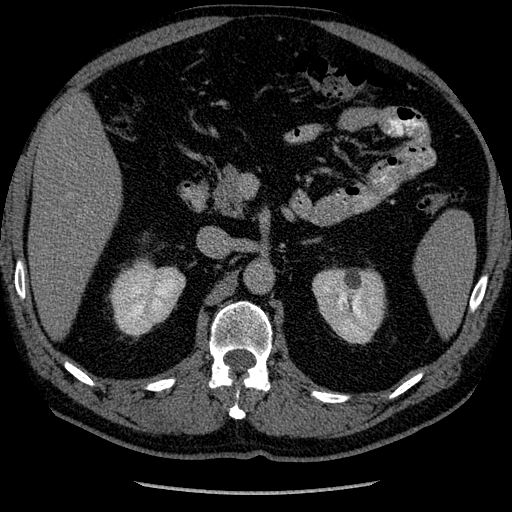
Picture 1: Contrast-enhanced CT (delayed phase), axial slice, soft-tissue window (W 450, L 110).
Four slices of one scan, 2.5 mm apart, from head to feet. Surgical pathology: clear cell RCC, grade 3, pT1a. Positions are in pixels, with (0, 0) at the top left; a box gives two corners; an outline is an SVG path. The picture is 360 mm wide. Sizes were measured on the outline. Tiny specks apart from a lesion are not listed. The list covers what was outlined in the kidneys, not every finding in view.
The edge of the right renal mass is seen (8 × 4 mm); box x1=142 y1=232 x2=148 y2=242. The picture shows the right kidney, 60 × 48 mm, about 165 HU; outline M146 256L158 267H177L185 276L186 283L170 316L139 336L119 331L113 319L108 296L114 278L124 264L130 266L133 259Z. Left kidney: 61 × 51 mm, mean 160 HU; outline M331 268H346L342 281L351 290L362 286L358 269L372 268L381 274L385 288L386 311L370 341L350 343L338 337L325 321L311 290L312 279L316 273Z. The picture shows a cyst in the upper pole of the left kidney, 16 × 13 mm, about 15 HU; outline M351 268H356L358 269L359 276L361 278V286L356 289L348 288L344 284L343 280L344 274L346 270Z.
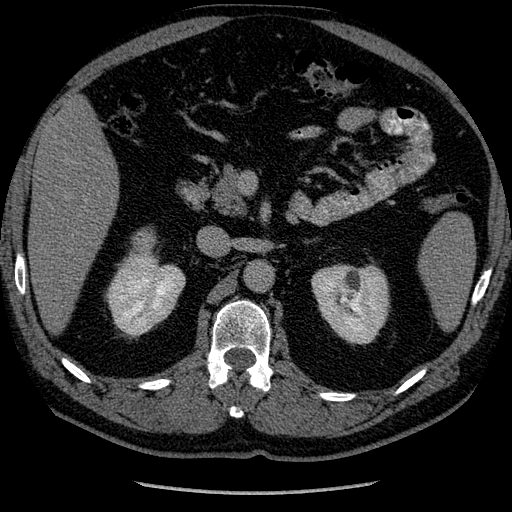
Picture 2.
Right renal mass: 26 × 20 mm, mean 90 HU; outline M146 226L153 227L157 239L153 256L148 258L132 257L129 254V249L131 246L130 237L133 232Z. Right kidney: 62 mm in long axis, mean 170 HU; outline M128 253L137 259H149L155 254L160 264H175L185 275L186 283L175 309L165 320L139 336H128L115 326L104 293L116 269V263Z. The picture shows the left kidney, 63 × 54 mm, averaging 160 HU; outline M339 263L357 268L372 263L383 271L388 285L389 311L385 323L372 341L363 345L348 342L337 336L321 316L310 282L312 275L318 270Z. Cyst in the upper pole of the left kidney: 16 mm in long axis, averaging 15 HU; outline M350 270H356L359 276V287L356 291L348 288L343 281L346 272Z.
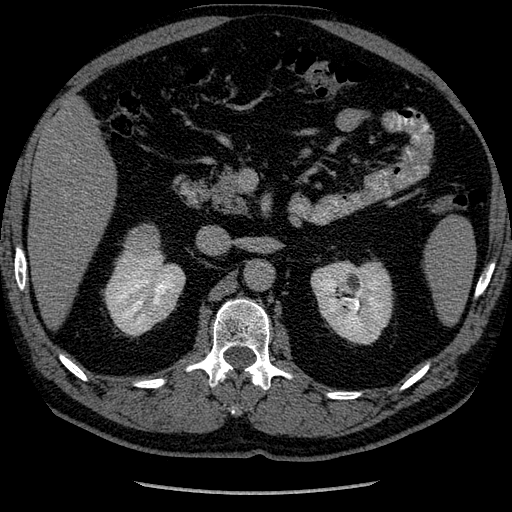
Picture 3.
The picture shows a right renal mass, 30 × 28 mm, averaging 110 HU; outline M141 223H154L158 229L160 237L161 253L157 258L148 262L135 261L126 255L123 250L122 243L127 231Z. The right kidney is seen (64 mm in long axis, averaging 170 HU); outline M122 250L130 259L141 263L157 259L162 252L165 255V261L177 263L186 277L177 305L169 316L137 336L126 335L117 329L102 298L101 290L113 270V261Z. Left kidney: 66 × 58 mm, about 160 HU; outline M341 260H348L356 266L369 260L383 262L393 285L394 305L389 321L378 339L368 345L354 343L340 337L328 326L320 314L310 284V276L316 268Z. A cyst in the upper pole of the left kidney is seen (13 × 9 mm, about 15 HU); outline M351 273L356 274L358 279L359 285L356 290H352L349 288L346 284L348 275Z.
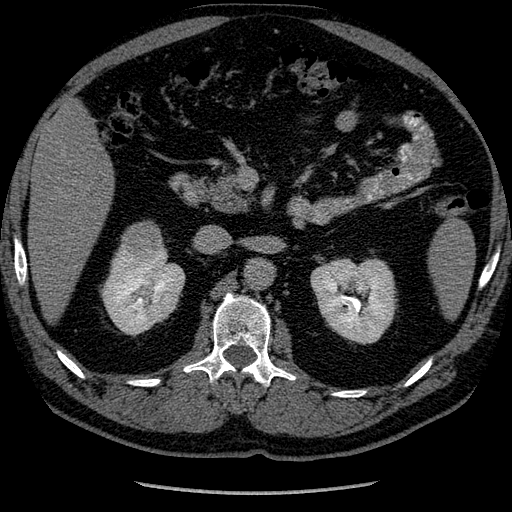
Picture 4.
Right kidney: 66 × 56 mm, averaging 170 HU; outline M118 246L130 262L145 268L162 259L166 250L167 261L178 264L185 273V283L177 307L169 317L142 333L133 336L120 332L109 317L99 291L109 272L114 252Z. A right renal mass is seen (34 mm in long axis, mean 115 HU); outline M149 220L154 221L160 229L165 252L161 259L151 265L142 267L131 262L119 251L120 236L129 225Z. The edge of the cyst in the upper pole of the left kidney is seen (6 × 5 mm); box x1=348 y1=280 x2=354 y2=287. The left kidney is seen (68 mm in long axis, mean 165 HU); outline M339 258H348L357 264L369 258L386 261L394 275L397 307L393 320L380 339L370 343H359L332 331L320 313L311 288V271L321 264Z.